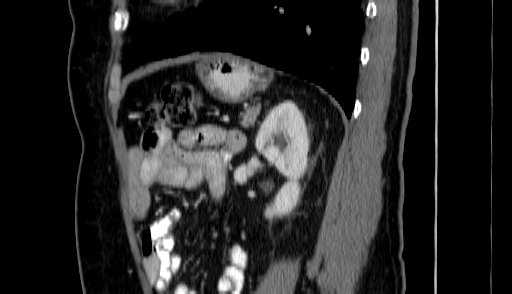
Contrast-enhanced CT, sagittal reformat, soft-tissue window.
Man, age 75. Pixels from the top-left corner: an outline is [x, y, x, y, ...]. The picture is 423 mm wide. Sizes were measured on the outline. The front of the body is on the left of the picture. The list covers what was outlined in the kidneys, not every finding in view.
The left kidney is seen (9.9 × 4.5 cm); outline [283, 100, 292, 100, 302, 113, 310, 140, 307, 166, 299, 179, 300, 195, 296, 205, 280, 217, 267, 217, 265, 210, 287, 179, 258, 153, 255, 137, 273, 106].